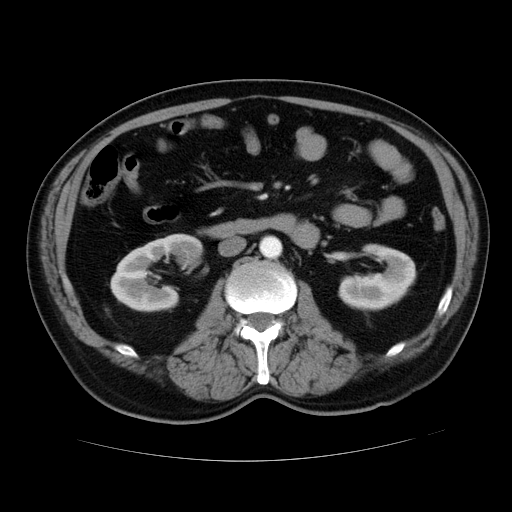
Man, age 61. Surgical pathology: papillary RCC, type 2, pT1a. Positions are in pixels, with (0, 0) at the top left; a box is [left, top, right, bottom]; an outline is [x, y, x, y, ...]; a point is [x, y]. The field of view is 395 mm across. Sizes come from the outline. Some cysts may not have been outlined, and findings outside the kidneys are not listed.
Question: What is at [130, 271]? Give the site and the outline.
Answer: Right kidney (part 1 of 2); outline [175, 233, 192, 235, 199, 240, 202, 250, 187, 242, 180, 246, 175, 259, 170, 255, 166, 262, 163, 257, 148, 267, 160, 277, 157, 287, 169, 285, 176, 288, 178, 301, 174, 307, 141, 311, 123, 304, 113, 295, 111, 278, 118, 262, 131, 250].
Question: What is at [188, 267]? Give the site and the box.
Answer: Right kidney (part 2 of 2), 9 × 6 mm; box [181, 266, 192, 273].
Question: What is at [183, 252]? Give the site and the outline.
Answer: Region outlined for the mass in the lower pole of the right kidney; outline [187, 243, 192, 243, 199, 247, 202, 251, 200, 261, 192, 267, 188, 265, 182, 266, 176, 261, 176, 254, 180, 247].
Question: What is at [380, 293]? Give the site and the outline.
Answer: Left kidney, 64 × 50 mm; outline [376, 244, 400, 251, 409, 257, 415, 267, 414, 280, 398, 301, 383, 308, 372, 310, 350, 306, 338, 295, 340, 282, 343, 277, 355, 273, 365, 275, 384, 271, 386, 262, 360, 255, 365, 245].
Axial slice of a contrast-enhanced CT, soft-tissue window (W 350, L 50).